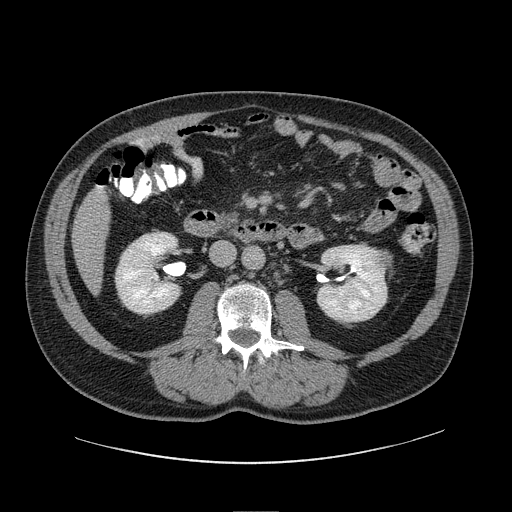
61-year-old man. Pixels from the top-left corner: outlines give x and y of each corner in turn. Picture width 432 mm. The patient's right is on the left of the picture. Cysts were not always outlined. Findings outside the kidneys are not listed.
Right kidney: 74 × 60 mm, mean 175 HU; <outline>156 230 171 233 178 239 181 253 179 255 170 255 163 261 183 262 183 274 176 278 181 293 171 306 150 315 135 313 124 307 117 295 114 277 119 258 128 244 144 234</outline>. The left kidney is seen (72 × 69 mm, about 155 HU); <outline>367 244 379 250 374 261 386 269 387 301 367 320 339 323 324 315 316 302 317 266 322 253 330 247</outline>. The edge of the mass in the middle part of the left kidney is seen (18 mm in long axis); <outline>380 250 387 250 392 254 391 267 380 267 376 263 376 256</outline>.
Delayed-phase CT, axial slice, soft-tissue window (W 400, L 50).